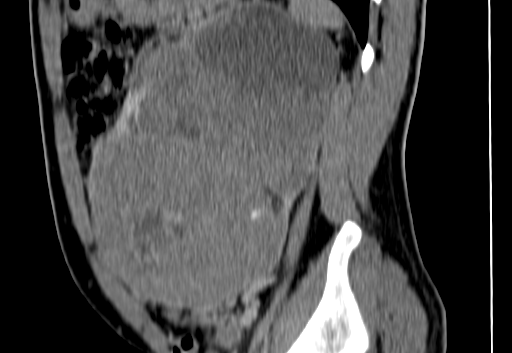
Sagittal reformat of a delayed-phase CT, soft-tissue window (W 300, L 70).
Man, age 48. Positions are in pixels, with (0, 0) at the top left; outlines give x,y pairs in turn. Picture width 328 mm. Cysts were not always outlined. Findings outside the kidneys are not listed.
Part of the tumor in the left kidney at the edge of the picture: outline (265,0,279,3,296,20,327,33,338,53,338,68,335,83,329,92,324,138,317,152,314,172,289,208,286,238,279,262,273,271,249,283,230,306,207,309,140,299,99,253,92,235,87,177,92,148,117,122,128,95,126,81,138,52,151,38,159,34,178,34,184,26,204,20,231,1).